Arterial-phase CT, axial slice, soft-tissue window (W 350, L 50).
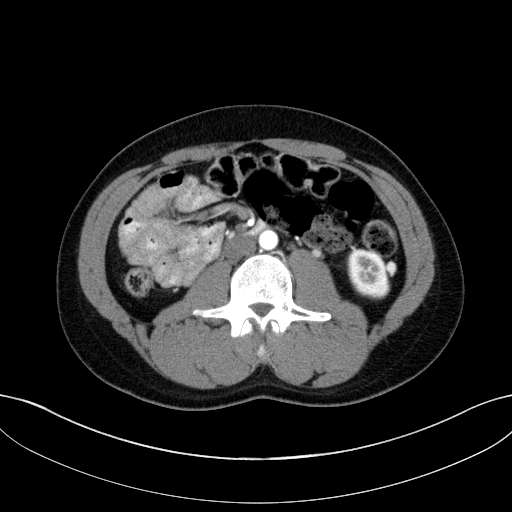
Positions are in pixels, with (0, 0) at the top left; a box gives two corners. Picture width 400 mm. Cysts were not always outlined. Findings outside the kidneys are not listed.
- Left kidney: 4.5 × 3.2 cm; box x1=347 y1=249 x2=390 y2=299